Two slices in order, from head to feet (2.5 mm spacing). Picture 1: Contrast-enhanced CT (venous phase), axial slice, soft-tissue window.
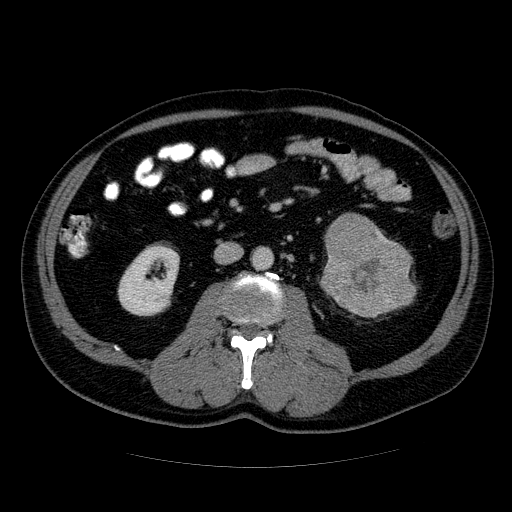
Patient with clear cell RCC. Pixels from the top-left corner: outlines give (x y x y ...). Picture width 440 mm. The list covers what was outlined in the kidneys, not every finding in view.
[{"finding": "right kidney", "details": "67 × 50 mm", "outline": "(150 245 167 246 176 251 179 258 170 306 164 311 152 316 140 316 126 311 120 304 118 287 128 265)"}, {"finding": "mass in the left kidney", "details": "99 × 76 mm", "outline": "(347 212 366 216 385 236 409 250 413 262 408 275 416 286 412 304 375 318 368 318 347 311 326 296 319 283 327 259 323 238 327 227 337 216)"}]
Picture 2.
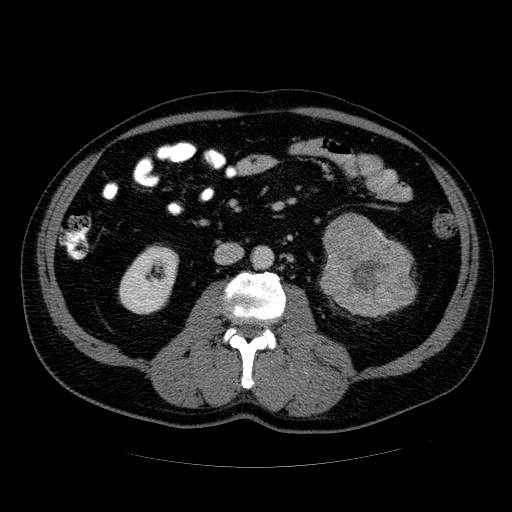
[{"finding": "right kidney", "details": "65 × 47 mm", "outline": "(148 247 167 247 178 258 167 305 149 314 128 310 120 303 118 292 120 280 127 267)"}, {"finding": "mass in the left kidney", "details": "100 × 75 mm", "outline": "(352 212 366 216 386 236 405 245 414 258 409 272 416 287 413 303 384 316 369 317 353 314 328 298 319 284 326 263 322 238 326 225 343 213)"}]